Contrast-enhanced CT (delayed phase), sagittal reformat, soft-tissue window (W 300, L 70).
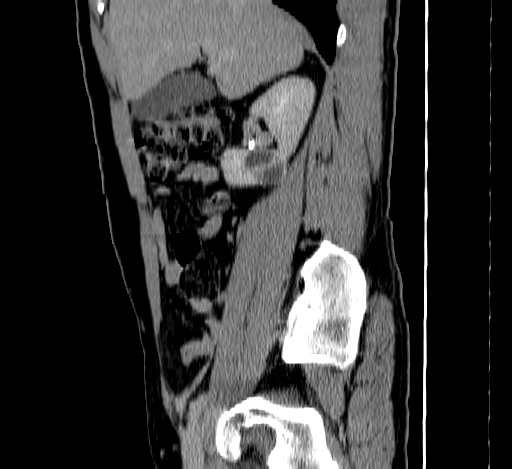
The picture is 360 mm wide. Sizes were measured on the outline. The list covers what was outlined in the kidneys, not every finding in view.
- Right kidney (part 1 of 2): 3.3 cm in long axis
- Right kidney (part 2 of 2): 6.2 × 4.2 cm, averaging 105 HU
- Right renal mass: 3.2 cm in long axis, mean 40 HU
Tissue diagnosis of the right renal mass: clear cell RCC.